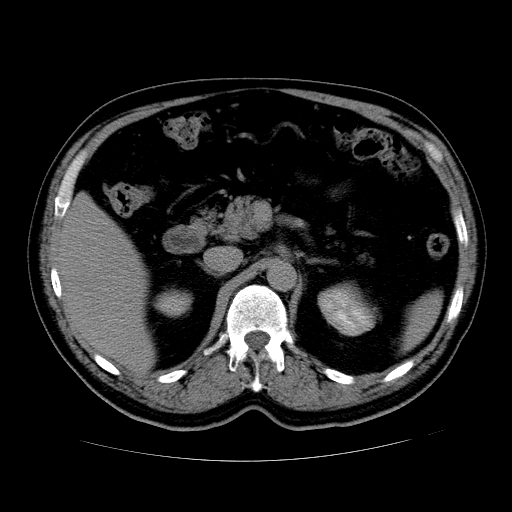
Picture 1: Contrast-enhanced CT (delayed phase), axial slice, soft-tissue window.
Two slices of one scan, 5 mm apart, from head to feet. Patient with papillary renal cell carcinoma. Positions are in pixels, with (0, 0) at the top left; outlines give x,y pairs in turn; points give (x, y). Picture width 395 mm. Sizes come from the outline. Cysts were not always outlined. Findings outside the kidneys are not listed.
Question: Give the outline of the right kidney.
Answer: Outline (172,287,175,289,187,290,192,295,192,302,190,310,175,318,168,317,158,312,153,304,153,300,157,294,165,289), 32 × 24 mm.
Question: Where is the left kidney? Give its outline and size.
Answer: Outline (344,281,354,281,369,301,378,309,378,318,374,326,353,336,340,333,327,323,320,310,317,298,320,291), 50 × 40 mm.
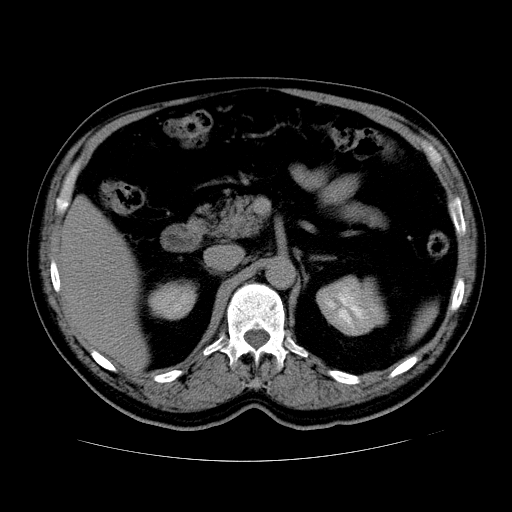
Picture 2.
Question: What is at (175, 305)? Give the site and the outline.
Answer: Right kidney, 42 × 32 mm; outline (185,279,196,284,197,296,192,309,186,316,180,319,169,320,155,317,150,313,146,300,150,291,156,288,157,284).
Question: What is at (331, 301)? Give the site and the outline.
Answer: Left kidney, 59 mm in long axis; outline (347,275,354,275,361,280,372,277,383,298,388,319,383,326,366,333,344,334,328,324,318,306,316,294,322,287).